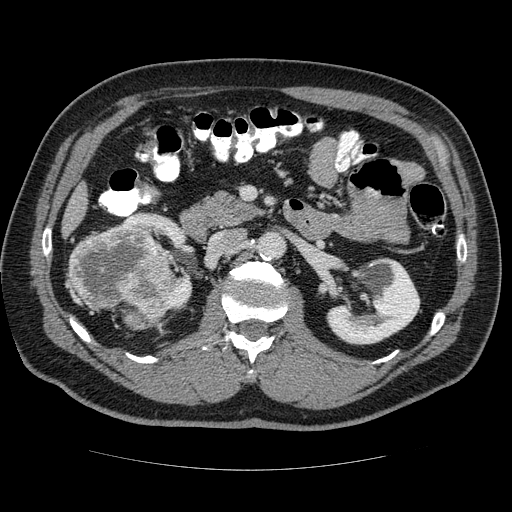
Picture 1: Axial slice of a contrast-enhanced CT (venous phase), soft-tissue window (W 400, L 50).
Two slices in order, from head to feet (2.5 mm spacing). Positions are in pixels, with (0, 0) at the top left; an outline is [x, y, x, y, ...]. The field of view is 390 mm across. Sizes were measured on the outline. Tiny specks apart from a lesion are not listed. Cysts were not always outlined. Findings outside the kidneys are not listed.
The picture shows a mass in the right kidney, 88 × 72 mm, averaging 85 HU; outline [124, 223, 149, 231, 164, 251, 174, 279, 168, 308, 156, 326, 137, 330, 129, 328, 123, 320, 123, 315, 126, 309, 133, 307, 123, 301, 112, 308, 97, 310, 90, 308, 83, 302, 67, 277, 70, 255, 81, 239, 93, 232, 101, 232]. The picture shows the right kidney, outline [139, 213, 157, 214, 177, 224, 184, 234, 183, 256, 187, 263, 178, 261, 176, 264, 188, 269, 191, 292, 188, 300, 181, 308, 168, 309, 175, 286, 171, 270, 174, 267, 171, 265, 169, 266, 162, 248, 172, 249, 168, 238, 161, 236, 161, 246, 148, 230, 124, 222, 127, 218]. The left kidney is seen; outline [381, 258, 386, 258, 396, 261, 404, 267, 414, 285, 419, 299, 418, 309, 413, 320, 408, 325, 397, 332, 375, 343, 360, 345, 351, 344, 341, 340, 332, 332, 328, 324, 326, 317, 328, 310, 335, 306, 345, 303, 345, 301, 343, 297, 345, 296, 350, 301, 351, 311, 355, 314, 374, 312, 375, 309, 371, 302, 371, 298, 373, 293, 379, 293, 383, 288, 389, 286, 393, 283, 394, 273, 391, 265, 387, 262, 375, 263, 362, 271, 360, 280, 359, 276, 362, 270, 364, 269, 367, 263, 373, 260]. A cyst in the middle part of the left kidney is seen (26 × 21 mm, averaging 15 HU); outline [379, 263, 389, 264, 393, 274, 393, 280, 390, 286, 383, 288, 379, 292, 373, 292, 361, 282, 361, 275, 365, 269].
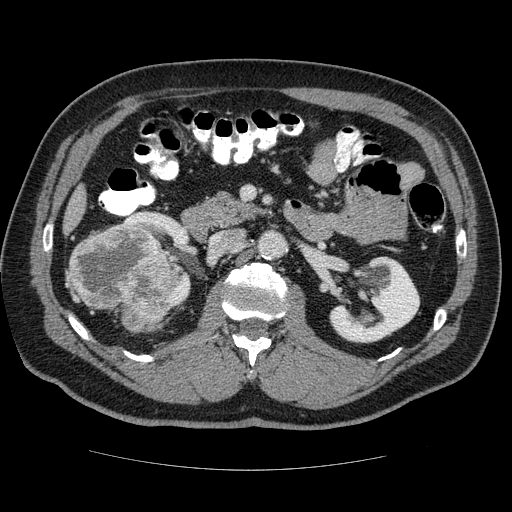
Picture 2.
A mass in the right kidney is seen (90 × 74 mm, about 85 HU); outline [128, 222, 144, 226, 159, 242, 175, 275, 176, 283, 171, 307, 160, 321, 156, 331, 135, 333, 129, 331, 121, 322, 119, 306, 111, 309, 91, 308, 71, 287, 66, 277, 71, 253, 76, 244, 92, 231]. The right kidney is seen; outline [154, 212, 165, 215, 181, 224, 188, 235, 185, 253, 187, 267, 178, 263, 189, 275, 190, 288, 187, 298, 178, 305, 172, 307, 177, 280, 163, 249, 172, 246, 171, 240, 165, 235, 159, 241, 143, 226, 124, 221, 136, 213]. The left kidney is seen; outline [386, 257, 396, 261, 406, 270, 417, 292, 419, 303, 415, 316, 390, 335, 374, 342, 355, 343, 343, 339, 335, 332, 329, 319, 331, 309, 343, 303, 338, 296, 343, 295, 350, 301, 345, 305, 353, 316, 365, 311, 376, 314, 370, 299, 371, 288, 388, 286, 391, 283, 391, 270, 386, 264, 369, 267, 363, 277, 363, 283, 361, 273, 375, 258]. A cyst in the middle part of the left kidney is seen (23 × 18 mm, averaging 20 HU); outline [378, 265, 387, 265, 390, 271, 390, 282, 388, 286, 377, 289, 368, 286, 363, 282, 363, 277, 368, 268].
Pathology of the mass in the right kidney: clear cell renal cell carcinoma.